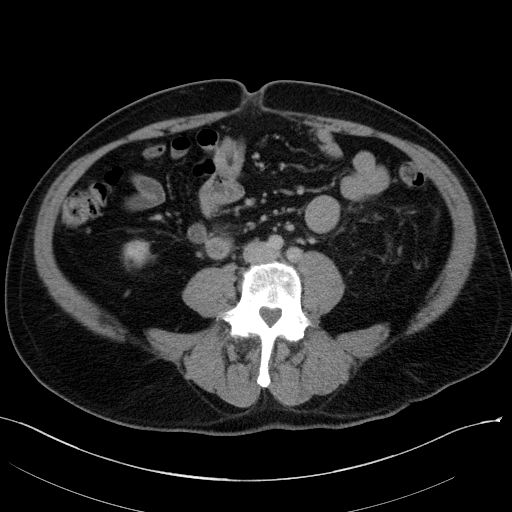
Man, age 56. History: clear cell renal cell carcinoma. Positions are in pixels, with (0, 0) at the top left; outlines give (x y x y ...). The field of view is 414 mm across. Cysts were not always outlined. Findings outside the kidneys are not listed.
[{"finding": "right kidney", "details": "2.5 × 2.3 cm, mean 50 HU", "outline": "(137 239 147 241 150 255 147 262 139 266 126 265 122 253 124 244)"}]
Contrast-enhanced CT (delayed phase), axial slice, soft-tissue window (W 350, L 50).